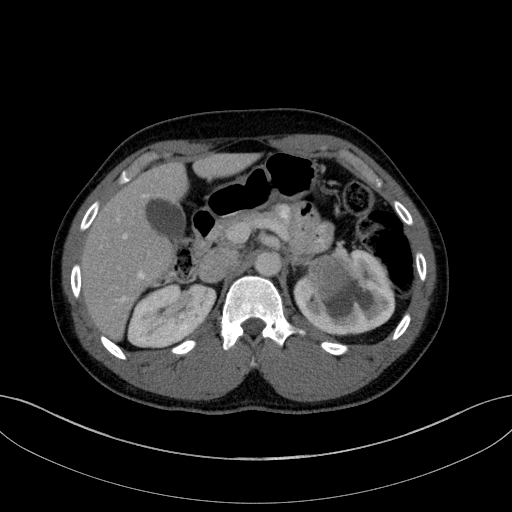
Axial slice of a contrast-enhanced CT (venous phase), soft-tissue window (W 450, L 110), mean of 3 thin slices.
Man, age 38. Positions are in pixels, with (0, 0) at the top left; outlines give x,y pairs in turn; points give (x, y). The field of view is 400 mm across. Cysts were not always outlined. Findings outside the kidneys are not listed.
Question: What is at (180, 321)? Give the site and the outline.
Answer: Right kidney, 7.8 × 4.4 cm; outline (197,284,214,289,216,297,204,320,180,341,164,347,140,347,129,340,128,331,134,308,150,293,170,285,177,285,181,291).
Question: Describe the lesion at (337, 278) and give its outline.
Answer: Tumor in the left kidney, 3.6 × 3.3 cm; outline (325,254,333,254,342,260,348,261,350,267,350,277,347,286,331,299,325,299,315,287,308,273,308,268,315,258).
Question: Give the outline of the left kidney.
Answer: Outline (356,250,368,252,384,266,392,284,395,307,390,319,371,330,344,335,328,333,310,323,301,314,294,298,294,288,298,279,308,274,319,295,327,300,329,308,341,312,348,308,351,300,348,285,351,266,348,261,340,258).
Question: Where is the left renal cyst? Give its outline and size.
Answer: Outline (366,291,370,291,372,296,372,303,368,306,363,305,360,303,359,298,359,295), 1.3 cm in long axis.
Pathology of the tumor in the left kidney: chromophobe RCC.